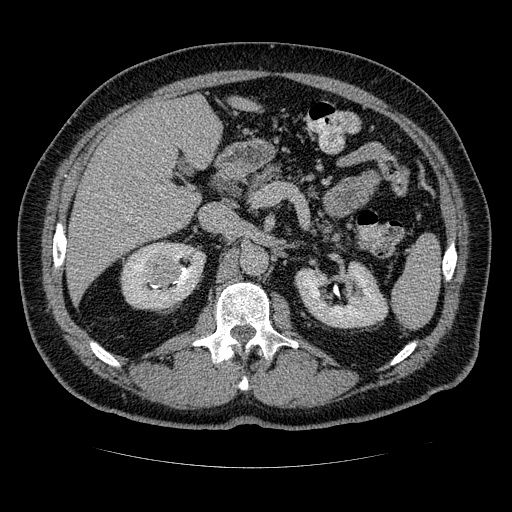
Picture 1: Delayed-phase CT, axial slice, soft-tissue window (W 350, L 50).
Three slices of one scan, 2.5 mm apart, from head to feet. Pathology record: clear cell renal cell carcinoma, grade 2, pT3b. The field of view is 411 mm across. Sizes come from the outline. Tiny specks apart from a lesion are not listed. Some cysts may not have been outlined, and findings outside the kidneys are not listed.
- Right renal mass: 3.3 × 3.1 cm, about 90 HU
- Right kidney: averaging 115 HU
- Left kidney: 8.1 × 5.6 cm
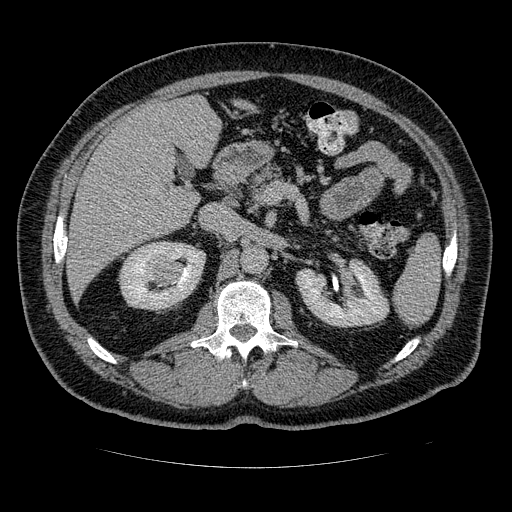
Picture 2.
- Right kidney: 7.6 × 5.6 cm, mean 115 HU
- Right renal mass: 3.2 cm in long axis, about 90 HU
- Left kidney: 8.1 × 5.7 cm
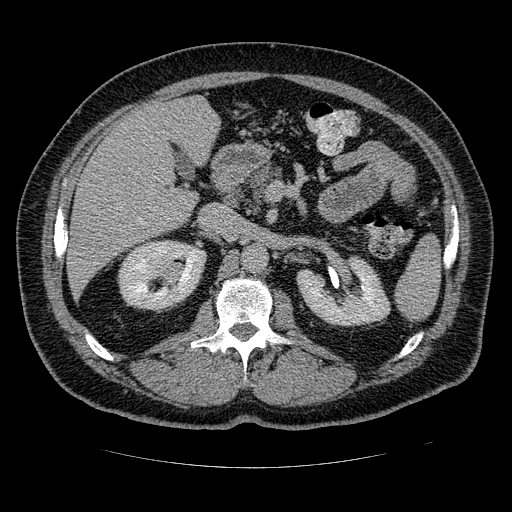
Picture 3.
- Right kidney: 7.8 cm in long axis, about 120 HU
- Right renal mass: 3.1 cm in long axis, mean 90 HU
- Left kidney: 8.1 × 5.9 cm